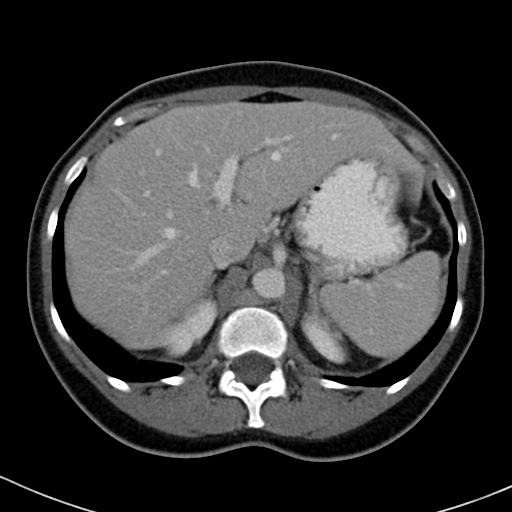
Picture 1: Venous-phase CT, axial slice, soft-tissue window.
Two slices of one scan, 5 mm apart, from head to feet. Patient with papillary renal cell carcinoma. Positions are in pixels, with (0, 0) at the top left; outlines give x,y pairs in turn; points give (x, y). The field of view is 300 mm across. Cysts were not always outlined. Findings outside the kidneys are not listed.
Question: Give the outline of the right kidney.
Answer: Outline (202,301,214,302,216,313,213,324,200,342,193,345,190,350,181,356,168,356,160,344,169,329,183,320,196,304).
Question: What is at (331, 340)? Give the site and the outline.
Answer: Left kidney, 3.6 cm in long axis; outline (310,313,316,313,324,316,334,329,338,330,341,334,347,349,346,361,330,361,315,351,301,328,301,321,303,316).
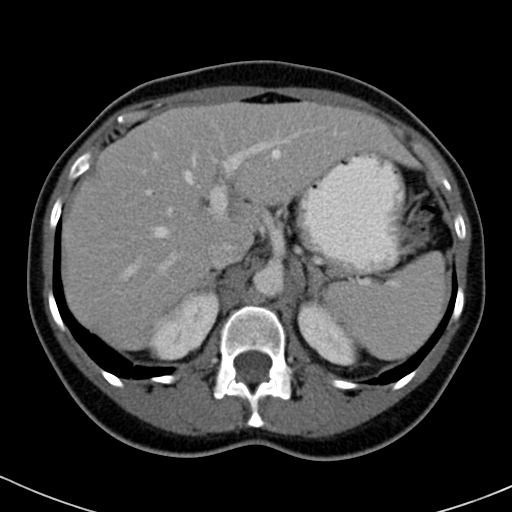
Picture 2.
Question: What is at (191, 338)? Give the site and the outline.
Answer: Right kidney, 5.2 × 2.8 cm; outline (214,292,218,299,218,312,200,347,174,360,162,360,152,356,148,344,156,321,173,310,188,294).
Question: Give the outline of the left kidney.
Answer: Outline (302,303,321,303,355,340,357,359,353,364,339,365,322,359,306,342,299,330,297,319,299,307), 4.7 × 2.3 cm.